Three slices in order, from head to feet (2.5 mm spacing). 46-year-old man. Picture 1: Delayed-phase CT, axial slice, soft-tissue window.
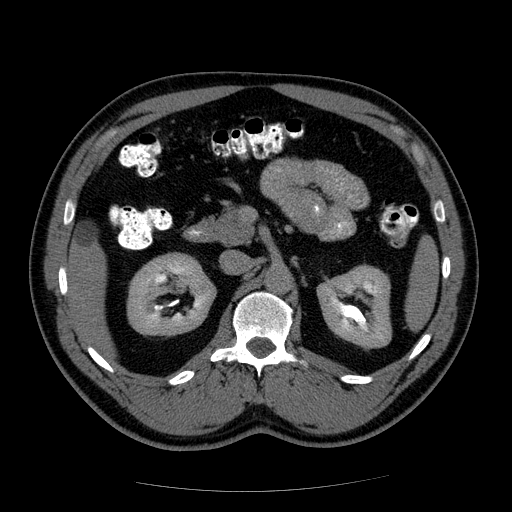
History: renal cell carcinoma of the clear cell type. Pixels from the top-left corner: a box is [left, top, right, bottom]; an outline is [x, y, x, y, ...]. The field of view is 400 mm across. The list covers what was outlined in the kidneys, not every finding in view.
The picture shows the right kidney, 74 mm in long axis; outline [167, 252, 185, 253, 194, 257, 216, 288, 215, 298, 204, 321, 189, 331, 167, 337, 146, 336, 135, 331, 128, 321, 126, 307, 129, 283, 134, 274, 147, 261]. Left kidney: 72 × 62 mm; outline [363, 264, 375, 267, 387, 274, 390, 283, 389, 316, 392, 330, 389, 344, 383, 347, 365, 349, 335, 335, 325, 323, 316, 291, 317, 285, 327, 278, 345, 274, 355, 266].
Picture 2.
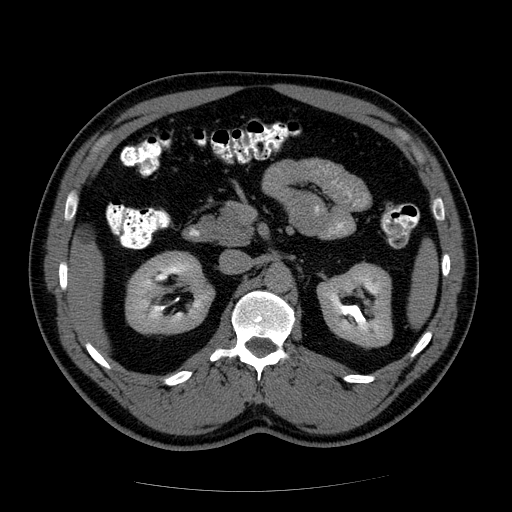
The right kidney is seen (75 mm in long axis); outline [169, 251, 188, 252, 199, 260, 205, 276, 215, 291, 204, 321, 187, 331, 169, 335, 147, 335, 135, 331, 127, 322, 125, 314, 129, 278, 142, 263, 157, 254]. The picture shows the left kidney, 73 × 63 mm; outline [361, 262, 386, 271, 391, 280, 393, 332, 389, 343, 366, 348, 331, 332, 325, 323, 316, 289, 319, 282, 344, 274].
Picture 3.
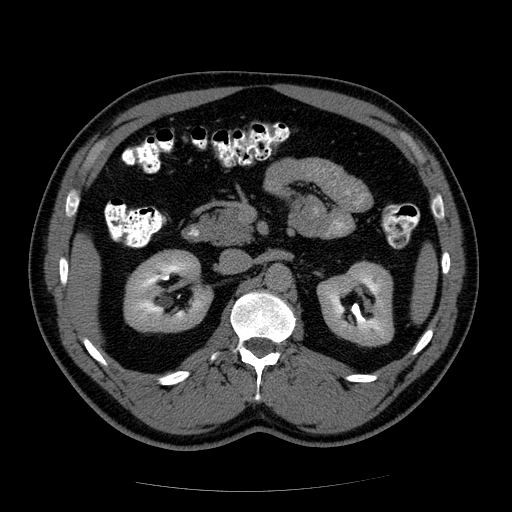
The picture shows the right kidney (part 1 of 2), 76 × 66 mm; outline [175, 249, 192, 253, 200, 263, 203, 282, 211, 285, 213, 293, 202, 322, 177, 332, 141, 332, 126, 323, 123, 314, 125, 285, 136, 266, 164, 250]. The right kidney (part 2 of 2) is seen (5 × 3 mm); box [177, 294, 180, 299]. The picture shows the left kidney, 72 mm in long axis; outline [363, 260, 383, 266, 393, 281, 394, 334, 389, 343, 374, 347, 359, 346, 334, 334, 325, 323, 316, 290, 321, 281, 346, 272, 350, 265].